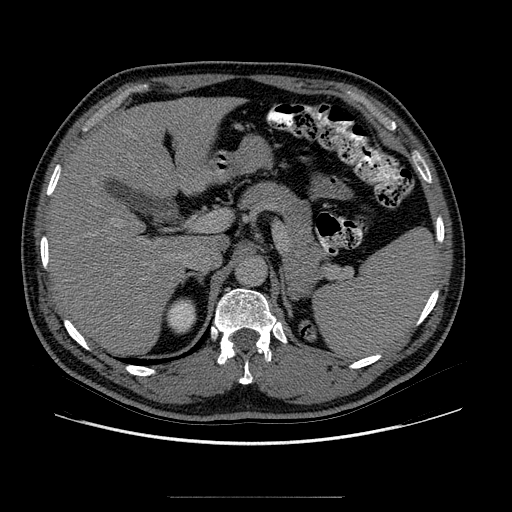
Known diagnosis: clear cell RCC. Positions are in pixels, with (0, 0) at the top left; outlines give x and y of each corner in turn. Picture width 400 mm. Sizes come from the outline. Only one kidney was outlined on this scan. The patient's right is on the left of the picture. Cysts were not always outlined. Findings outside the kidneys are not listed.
[{"finding": "right kidney", "details": "2.9 × 2.3 cm", "outline": "<outline>176 300 192 300 195 305 194 322 184 332 178 333 174 332 168 327 167 322 167 312 170 306</outline>"}]
Contrast-enhanced CT (delayed phase), axial slice, soft-tissue window (W 450, L 110), mean of 5 thin slices.